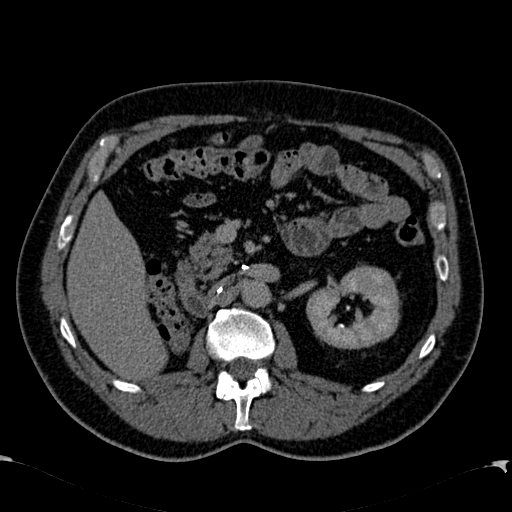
Contrast-enhanced CT (delayed phase), axial slice, soft-tissue window (W 450, L 110), mean of 3 thin slices.
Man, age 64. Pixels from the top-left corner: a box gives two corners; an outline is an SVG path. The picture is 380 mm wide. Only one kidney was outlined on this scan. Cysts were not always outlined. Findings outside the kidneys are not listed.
[{"finding": "left kidney (part 1 of 2)", "details": "5 × 4 mm", "box": "x1=346 y1=305 x2=350 y2=310"}, {"finding": "left kidney (part 2 of 2)", "details": "72 × 60 mm, about 105 HU", "outline": "M361 265L386 271L394 281L399 301V318L393 334L383 341L358 349L334 347L320 341L306 314L309 295L330 280L339 282L347 273Z"}]